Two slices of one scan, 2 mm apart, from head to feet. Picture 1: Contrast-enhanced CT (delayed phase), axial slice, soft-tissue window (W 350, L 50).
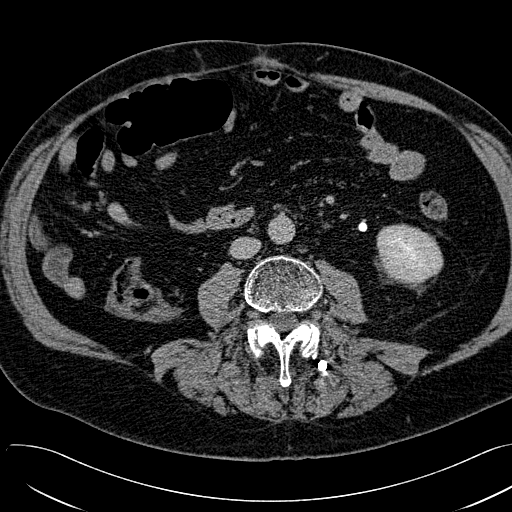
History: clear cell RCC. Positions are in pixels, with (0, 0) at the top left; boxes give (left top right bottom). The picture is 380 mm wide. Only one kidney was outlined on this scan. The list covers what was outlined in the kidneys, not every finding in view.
Left kidney: 5.5 cm in long axis, mean 110 HU; box (377 223 443 285).
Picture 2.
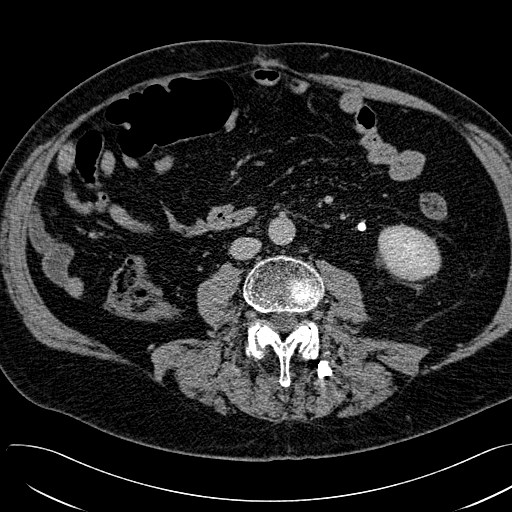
Left kidney: 5.2 × 3.9 cm, averaging 110 HU; box (378 224 441 281).